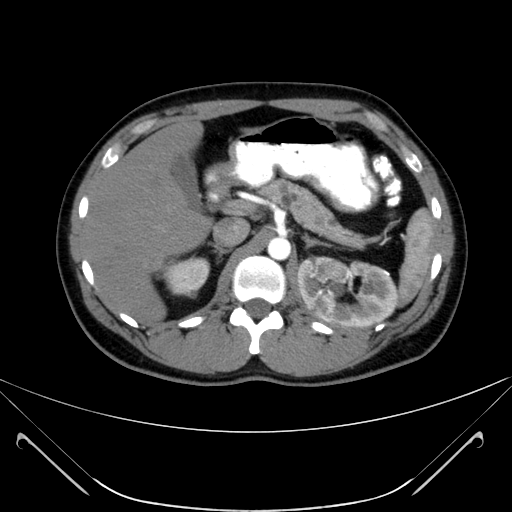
Arterial-phase CT, axial slice, soft-tissue window, mean of 3 thin slices.
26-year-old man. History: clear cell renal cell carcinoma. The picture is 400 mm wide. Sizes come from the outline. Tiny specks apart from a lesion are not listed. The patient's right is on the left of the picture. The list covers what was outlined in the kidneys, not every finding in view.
The picture shows the outer part of the right renal mass, 1.7 × 1.2 cm. The right kidney is seen (4.0 cm in long axis). Left kidney: 8.2 × 5.6 cm.